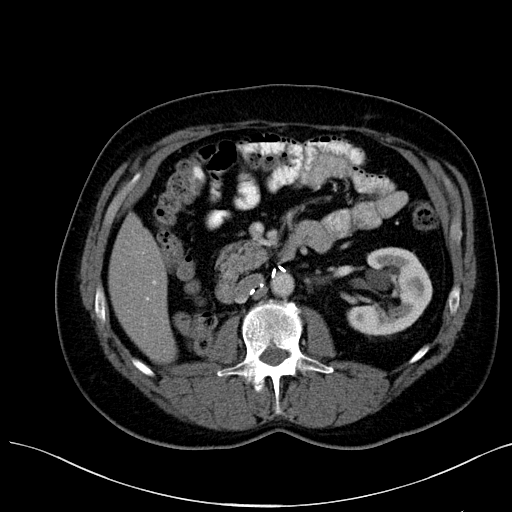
TECHNIQUE: Axial slice of a contrast-enhanced CT, soft-tissue window.
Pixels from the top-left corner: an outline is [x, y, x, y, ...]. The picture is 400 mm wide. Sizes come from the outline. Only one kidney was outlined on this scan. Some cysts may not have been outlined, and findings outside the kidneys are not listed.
FINDINGS: The picture shows the left kidney, 75 × 60 mm; outline [390, 247, 412, 252, 425, 270, 432, 288, 431, 298, 419, 318, 405, 328, 386, 335, 366, 334, 350, 326, 347, 316, 349, 309, 367, 303, 356, 301, 357, 296, 378, 302, 386, 311, 390, 305, 400, 303, 392, 283, 383, 289, 358, 287, 360, 279, 366, 279, 367, 271, 371, 268, 367, 262, 368, 253].